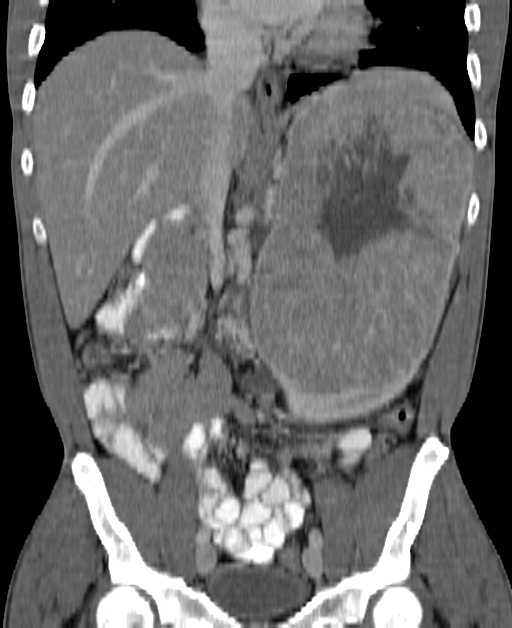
Contrast-enhanced CT, coronal reformat, soft-tissue window.
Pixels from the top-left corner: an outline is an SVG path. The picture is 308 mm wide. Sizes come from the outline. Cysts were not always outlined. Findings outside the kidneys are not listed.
Left kidney: outline M289 379L315 394H334L343 389H380L406 379L410 381L391 402L366 417L348 418L340 423H305L287 411L279 381Z. The picture shows the region outlined for the tumor in the left kidney, outline M341 80H349L362 89L381 90L388 95H401L408 100H420L454 116L469 141L473 155L471 187L465 199L459 229V251L453 264L448 297L432 347L413 377L400 383H388L380 388H343L334 393H315L300 387L289 378L275 377L259 356L250 327V286L253 282L259 250L274 217V187L277 181L275 170L284 157L292 120L307 96L327 85L336 84Z.
Tissue diagnosis of the tumor in the left kidney: chromophobe renal cell carcinoma.